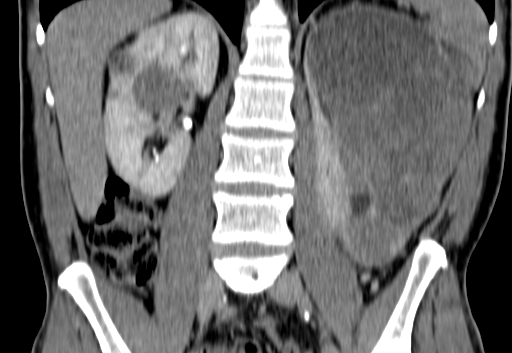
Coronal reformat of a delayed-phase CT, soft-tissue window.
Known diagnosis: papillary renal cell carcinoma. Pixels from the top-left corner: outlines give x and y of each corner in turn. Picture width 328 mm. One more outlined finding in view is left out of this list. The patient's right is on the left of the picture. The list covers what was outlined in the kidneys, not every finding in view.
- Right kidney: <outline>198 7 212 16 220 29 213 86 210 94 205 97 197 96 183 115 184 126 190 134 191 148 177 182 165 196 147 198 132 192 128 184 119 178 106 152 103 116 109 73 129 75 134 71 135 57 123 48 131 42 139 28 177 12</outline>
- Left kidney: <outline>309 89 317 99 327 122 328 150 335 169 335 183 341 189 343 206 339 211 335 225 325 212 317 188 316 138</outline>